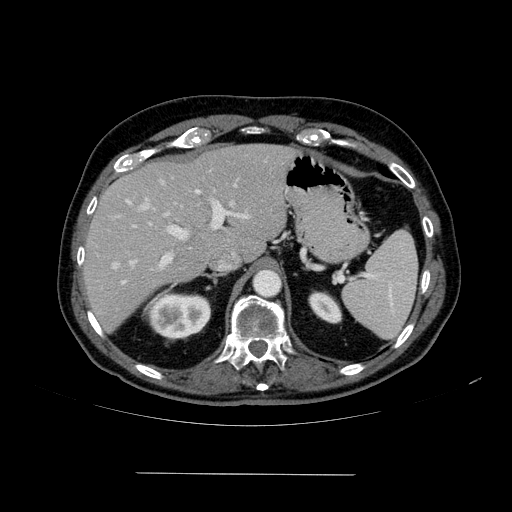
Picture 1: Axial slice of a contrast-enhanced CT, soft-tissue window (W 400, L 90).
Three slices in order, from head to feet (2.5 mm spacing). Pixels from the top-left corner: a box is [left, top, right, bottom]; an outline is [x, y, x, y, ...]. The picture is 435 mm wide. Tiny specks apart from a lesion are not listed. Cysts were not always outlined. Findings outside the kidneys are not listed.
| Finding | Details | Position |
|---|---|---|
| Right kidney (part 1 of 2) | – | box [151, 294, 161, 300] |
| Right kidney (part 2 of 2) | 54 × 42 mm | outline [164, 293, 199, 295, 207, 298, 210, 307, 210, 316, 205, 327, 183, 338, 160, 335, 150, 325, 164, 328, 168, 323, 169, 309, 159, 302] |
| Outer part of the right renal mass | 30 mm in long axis | outline [163, 294, 163, 295, 160, 298, 159, 302, 160, 304, 165, 306, 168, 309, 168, 323, 164, 327, 153, 327, 147, 319, 144, 313, 144, 308, 148, 302] |
| Left kidney | 34 mm in long axis, mean 190 HU | outline [316, 291, 327, 294, 338, 305, 342, 316, 341, 320, 335, 323, 322, 320, 313, 312, 309, 304, 309, 295] |
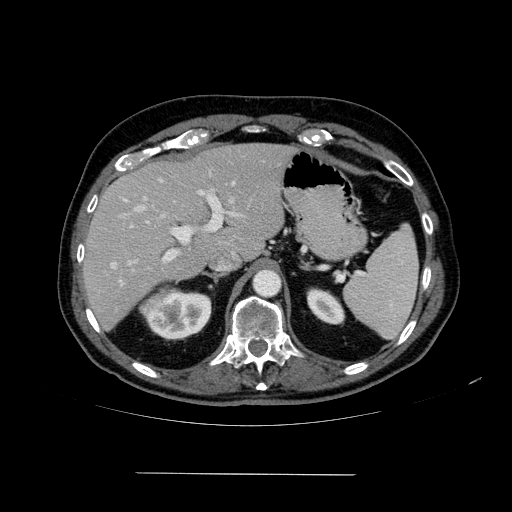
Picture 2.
| Finding | Details | Position |
|---|---|---|
| Right renal mass | 41 × 30 mm, about 135 HU | outline [162, 283, 168, 283, 174, 289, 167, 298, 170, 308, 169, 325, 163, 328, 150, 327, 139, 313, 138, 306, 140, 301, 152, 294] |
| Right kidney | – | outline [175, 289, 186, 292, 199, 292, 207, 295, 211, 302, 211, 311, 206, 325, 198, 332, 179, 339, 167, 339, 155, 334, 147, 325, 150, 328, 162, 329, 169, 326, 171, 308, 168, 299] |
| Left kidney | 41 × 23 mm, averaging 185 HU | outline [316, 288, 325, 290, 332, 294, 342, 306, 344, 317, 342, 322, 334, 324, 317, 318, 307, 303, 306, 290] |
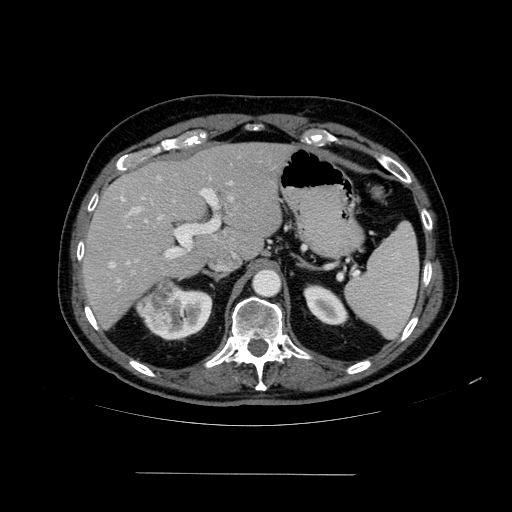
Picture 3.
| Finding | Details | Position |
|---|---|---|
| Right renal mass | 47 mm in long axis, about 125 HU | outline [163, 278, 169, 278, 176, 283, 177, 288, 171, 312, 171, 322, 169, 327, 164, 329, 152, 330, 147, 327, 135, 309, 135, 304, 152, 289, 155, 283] |
| Right kidney | – | outline [177, 286, 183, 290, 198, 290, 207, 293, 212, 300, 211, 310, 206, 324, 199, 331, 180, 339, 168, 340, 155, 335, 148, 328, 160, 331, 169, 327] |
| Left kidney | 45 × 25 mm | outline [311, 285, 317, 285, 330, 290, 342, 303, 347, 314, 346, 320, 339, 324, 330, 324, 316, 317, 306, 303, 304, 294, 305, 287] |
Pathology of the right renal mass: clear cell RCC.